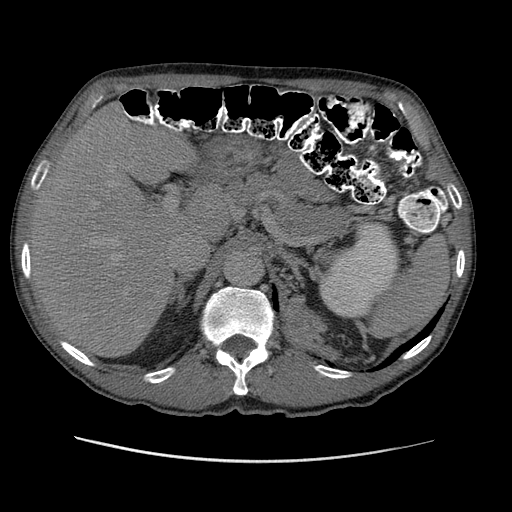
Picture 1: Axial slice of a contrast-enhanced CT (delayed phase), soft-tissue window (W 450, L 110).
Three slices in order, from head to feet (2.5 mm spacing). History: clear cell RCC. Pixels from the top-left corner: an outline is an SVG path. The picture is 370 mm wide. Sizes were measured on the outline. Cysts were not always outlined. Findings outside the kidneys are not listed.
[{"finding": "left kidney", "details": "7.5 × 4.6 cm, mean 150 HU", "outline": "M367 220L380 221L389 227L399 249V268L388 290L378 297L362 316H340L325 305L320 295L321 274L337 253L352 244L357 223Z"}]
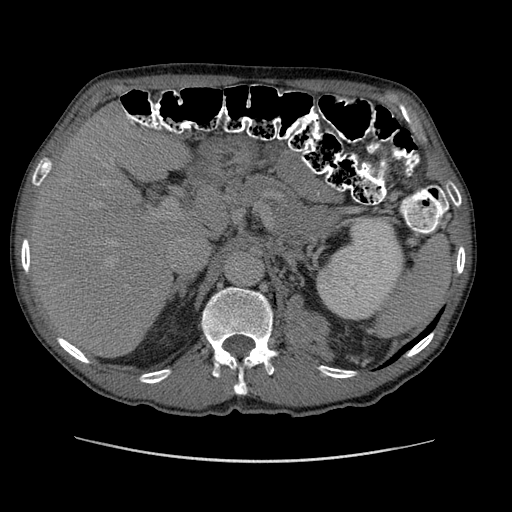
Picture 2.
[{"finding": "left kidney", "details": "7.9 × 5.2 cm, averaging 155 HU", "outline": "M360 216L383 217L393 226L401 245L403 269L390 293L369 316L358 319L338 316L321 299L315 281L330 254L348 242L352 218Z"}]
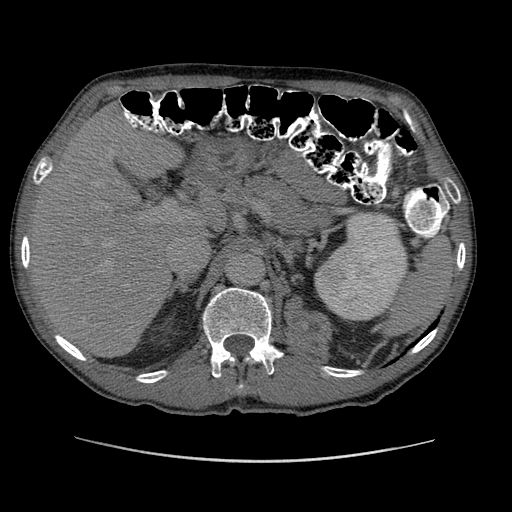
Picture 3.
[{"finding": "left kidney", "details": "8.2 × 5.9 cm, mean 150 HU", "outline": "M360 211L381 212L391 215L398 224L408 258L407 271L391 303L376 316L360 320L341 317L325 305L315 290V270L330 251L344 242L345 222L349 215Z"}]